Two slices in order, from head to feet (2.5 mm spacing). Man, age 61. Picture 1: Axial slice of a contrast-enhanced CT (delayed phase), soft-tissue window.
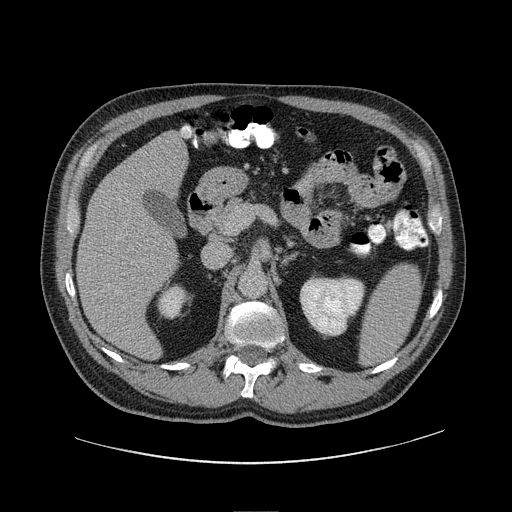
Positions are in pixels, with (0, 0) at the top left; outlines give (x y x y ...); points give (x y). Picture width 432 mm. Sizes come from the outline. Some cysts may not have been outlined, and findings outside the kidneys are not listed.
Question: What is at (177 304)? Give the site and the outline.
Answer: Right kidney, 32 mm in long axis; outline (173 284 180 284 187 292 187 299 181 308 179 315 171 319 165 318 159 314 156 306 156 300 159 294 167 286).
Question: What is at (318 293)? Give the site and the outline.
Answer: Left kidney, 58 × 54 mm; outline (311 276 352 276 364 284 361 306 348 321 346 331 339 335 327 336 316 331 303 313 300 288).
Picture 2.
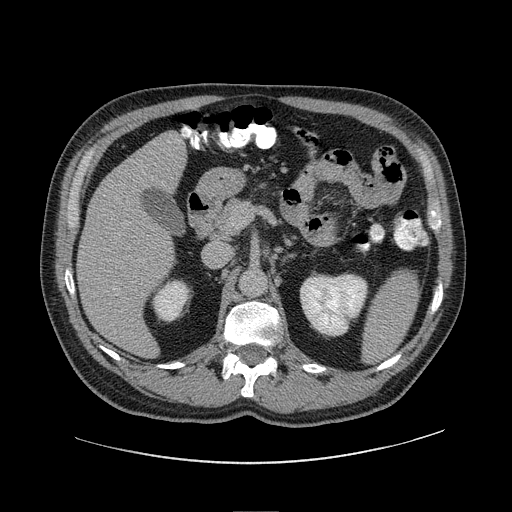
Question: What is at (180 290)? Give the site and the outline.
Answer: Right kidney, 39 mm in long axis; outline (173 279 181 279 190 288 189 297 179 317 170 322 165 322 157 317 152 307 151 300 156 291 165 282).
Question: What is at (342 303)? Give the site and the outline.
Answer: Left kidney, 61 × 56 mm; outline (352 273 361 276 367 284 368 292 359 315 351 322 347 331 341 335 328 336 311 327 300 303 300 287 305 279 316 274 336 276).